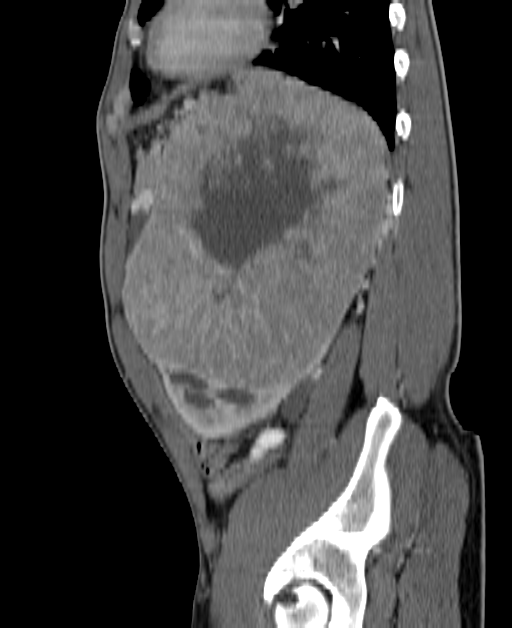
Contrast-enhanced CT, sagittal reformat, soft-tissue window (W 450, L 110).
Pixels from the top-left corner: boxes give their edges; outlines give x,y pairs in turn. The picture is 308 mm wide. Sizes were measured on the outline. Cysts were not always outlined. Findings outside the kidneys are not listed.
Region outlined for the mass in the left kidney (part 1 of 3): outline (155,210,157,210,158,210,158,212,156,217,153,219,153,227,151,228,149,228,148,229,148,237,147,239,147,242,146,244,144,245,143,247,140,247,140,246,142,242,142,240,143,236,147,229,148,228,149,226,152,222,152,220,154,218,154,211). The region outlined for the mass in the left kidney (part 2 of 3) is seen; box (left=163, top=240, right=167, bottom=247). The region outlined for the mass in the left kidney (part 3 of 3) is seen; outline (282,80,301,80,358,106,378,125,387,146,388,156,385,162,389,175,387,181,388,207,373,262,326,352,306,377,289,388,279,384,271,388,230,388,223,383,210,383,203,378,196,378,189,382,188,375,184,373,176,375,182,382,172,382,167,375,159,372,149,362,137,342,126,317,123,291,136,256,136,263,143,272,147,271,152,282,157,284,167,281,162,272,167,266,166,260,169,255,175,261,178,270,170,281,174,283,178,280,182,282,184,281,183,255,187,246,182,230,169,237,169,226,164,212,167,206,161,202,157,187,159,182,158,159,174,126,197,101,209,95,226,95,234,90,270,90). The picture shows the left kidney, outline (163,375,167,375,175,384,190,384,196,379,203,379,231,389,271,389,279,384,289,392,274,412,260,422,228,438,204,438,193,432,177,413,164,387).
The mass in the left kidney proved to be chromophobe renal cell carcinoma.